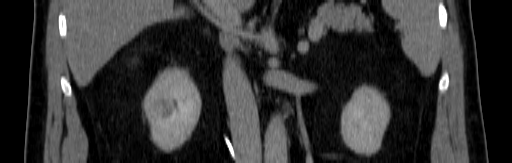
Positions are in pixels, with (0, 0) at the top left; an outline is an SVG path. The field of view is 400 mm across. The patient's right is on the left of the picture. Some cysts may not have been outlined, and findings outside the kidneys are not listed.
FINDINGS:
1. A tumor in the right kidney is seen (2.5 × 2.2 cm); outline M156 96H169L172 98L175 99L177 103V107L174 116L169 120H154L149 117L147 111V106L149 100Z.
2. The picture shows the right kidney, outline M169 67H178L186 71L198 89L201 108L190 136L181 146L166 152L151 139V128L143 110V100L161 71Z.
3. Left kidney: 5.6 × 3.8 cm; outline M362 86H370L383 95L389 110V119L381 143L376 152L369 156H362L354 152L347 145L341 132L343 109L355 90Z.
IMPRESSION: Tissue diagnosis of the tumor in the right kidney: renal cell carcinoma of the clear cell type.
Coronal reformat of a contrast-enhanced CT (delayed phase), soft-tissue window (W 450, L 110).